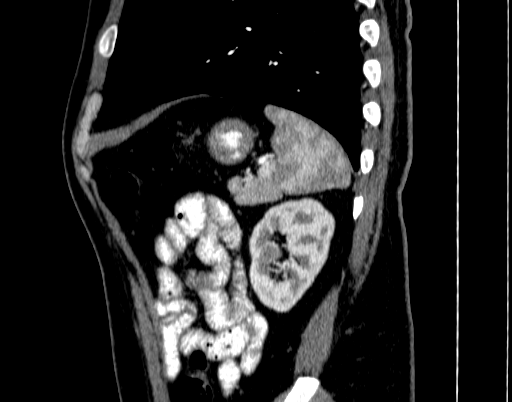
Sagittal reformat of a contrast-enhanced CT (arterial phase), soft-tissue window (W 300, L 70).
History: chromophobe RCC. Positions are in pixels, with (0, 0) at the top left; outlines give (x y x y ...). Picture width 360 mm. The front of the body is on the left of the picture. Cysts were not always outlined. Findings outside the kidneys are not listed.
The picture shows the left kidney, 8.4 × 5.5 cm; outline (314 199 331 213 334 220 329 249 322 267 290 309 278 312 261 303 252 285 250 239 255 226 270 207 288 200).